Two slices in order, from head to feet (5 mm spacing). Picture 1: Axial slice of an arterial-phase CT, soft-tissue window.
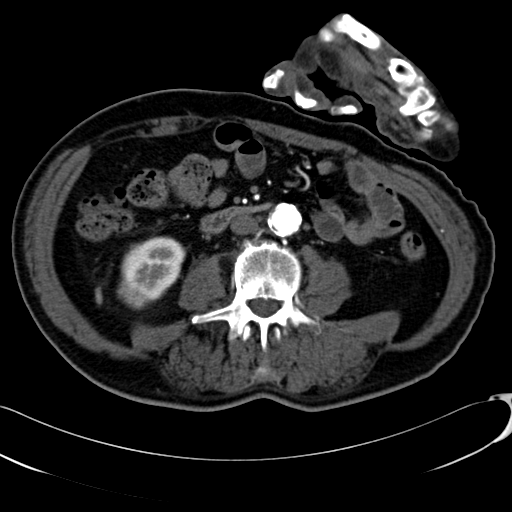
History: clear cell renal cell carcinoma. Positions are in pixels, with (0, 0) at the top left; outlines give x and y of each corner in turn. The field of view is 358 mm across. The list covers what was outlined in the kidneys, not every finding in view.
- Outer part of the right renal mass: 10 × 8 mm; <outline>121 286 125 292 129 290 132 291 130 292 127 297 124 297 119 294 119 290</outline>
- Right kidney: 58 mm in long axis; <outline>151 237 174 238 186 251 177 280 162 296 145 307 134 309 128 307 117 291 124 253 133 243</outline>
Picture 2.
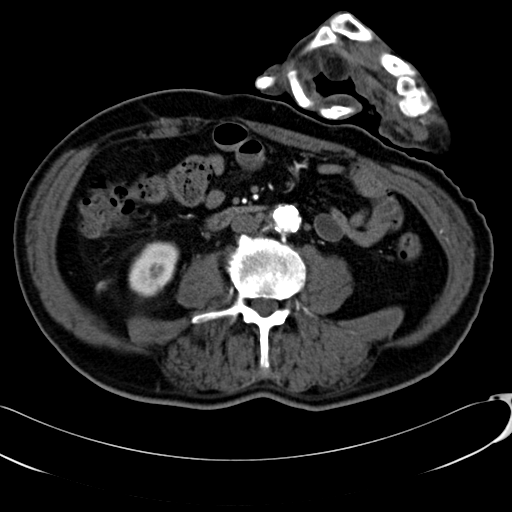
- Right kidney: 47 mm in long axis; <outline>162 240 174 242 179 250 179 256 172 281 157 295 138 298 130 291 128 284 128 272 132 258 147 242</outline>